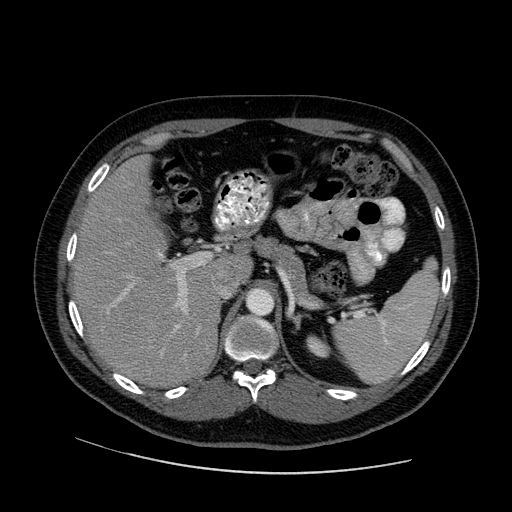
TECHNIQUE: Axial slice of a contrast-enhanced CT, soft-tissue window (W 450, L 110).
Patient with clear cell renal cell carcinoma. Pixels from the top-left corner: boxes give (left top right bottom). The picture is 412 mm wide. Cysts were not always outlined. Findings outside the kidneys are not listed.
FINDINGS: The left kidney is seen (23 × 14 mm, about 140 HU); box (306 335 330 357).